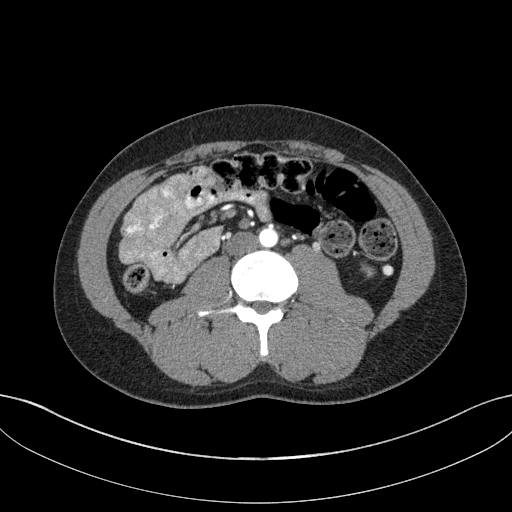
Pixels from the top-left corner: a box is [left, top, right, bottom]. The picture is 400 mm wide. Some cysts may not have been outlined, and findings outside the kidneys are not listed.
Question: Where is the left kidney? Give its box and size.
Answer: Box [363, 266, 372, 275], 10 × 6 mm.
Axial slice of a contrast-enhanced CT (arterial phase), soft-tissue window (W 400, L 40).